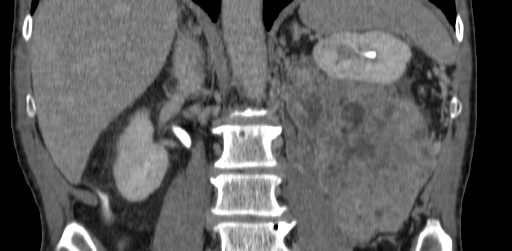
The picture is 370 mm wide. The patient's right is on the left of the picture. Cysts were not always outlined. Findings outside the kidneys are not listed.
The picture shows the right kidney, 6.9 × 3.8 cm. The picture shows a left renal mass, 14.2 × 9.1 cm. Left kidney: 7.2 × 3.7 cm.
Tissue diagnosis of the left renal mass: clear cell renal cell carcinoma.
Delayed-phase CT, coronal reformat, soft-tissue window.